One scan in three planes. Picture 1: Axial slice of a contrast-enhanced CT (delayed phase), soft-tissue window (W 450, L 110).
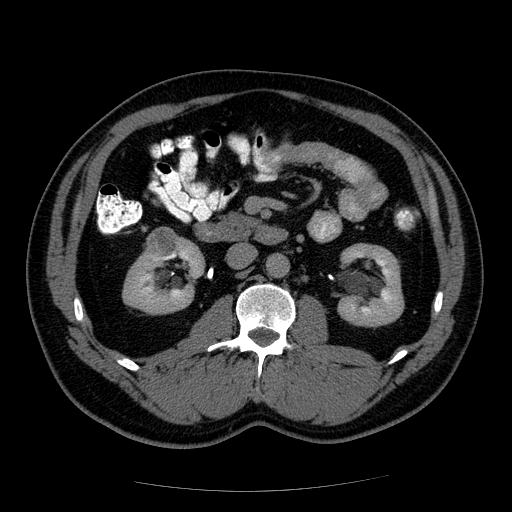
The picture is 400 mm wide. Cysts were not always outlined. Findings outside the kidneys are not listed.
FINDINGS:
1. A tumor in the right kidney is seen (27 × 25 mm).
2. The right kidney is seen (73 × 55 mm).
3. Edge of the left renal cyst: 8 × 6 mm.
4. The left kidney is seen (69 mm in long axis).
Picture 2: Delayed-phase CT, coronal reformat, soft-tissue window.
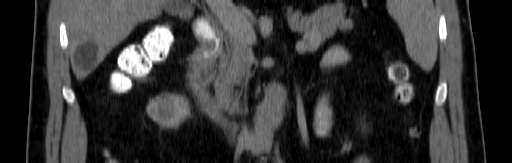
FINDINGS:
1. A tumor in the right kidney is seen (28 mm in long axis).
2. The right kidney is seen.
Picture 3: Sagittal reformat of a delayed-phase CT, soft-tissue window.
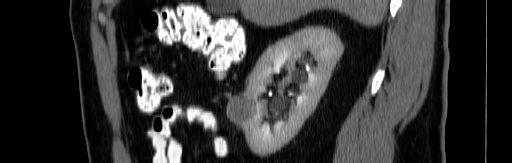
FINDINGS:
1. A tumor in the right kidney is seen (28 × 25 mm).
2. The right kidney is seen.
Whole tumor in the right kidney: 27 × 25 mm across and 28 mm from top to bottom; volume about 8.8 mL. Its size fits the recorded stage, pT1a.
IMPRESSION: Tissue diagnosis of the tumor in the right kidney: clear cell RCC.